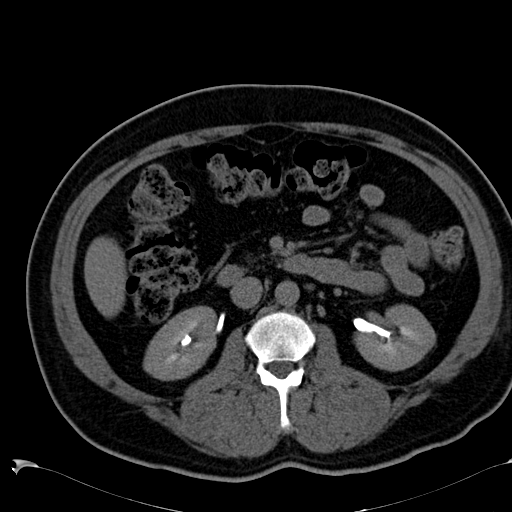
Picture 1: Axial slice of a contrast-enhanced CT (delayed phase), soft-tissue window (W 450, L 110).
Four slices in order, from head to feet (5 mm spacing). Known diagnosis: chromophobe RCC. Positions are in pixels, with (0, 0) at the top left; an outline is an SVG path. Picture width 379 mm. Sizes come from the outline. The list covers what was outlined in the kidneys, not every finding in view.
FINDINGS:
1. Right kidney: 68 × 42 mm; outline M206 306L213 309L217 318L216 346L201 368L186 377L173 380L155 378L143 369V361L150 340L168 319L191 307Z.
2. The picture shows the left kidney, 61 × 50 mm; outline M405 304L418 310L430 322L436 335L434 346L417 363L407 368L390 371L378 368L361 356L356 347L354 333L369 313L376 312L383 316L387 308Z.
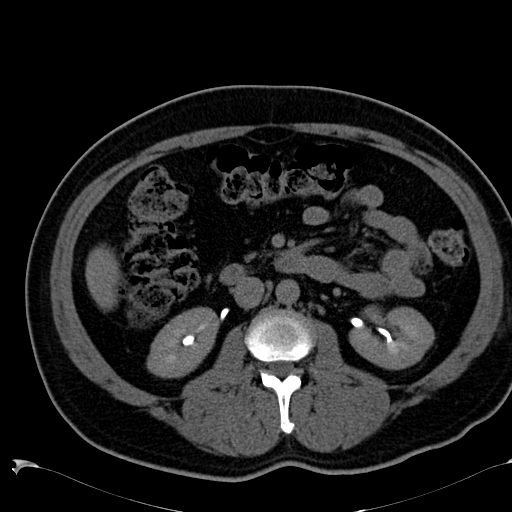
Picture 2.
FINDINGS:
1. The right kidney is seen (66 × 39 mm); outline M206 307L214 310L219 321L212 349L196 369L180 377L169 378L155 375L147 369L146 364L151 343L164 324L192 308Z.
2. The picture shows the left kidney, 64 × 47 mm; outline M375 305L385 313L402 306L414 309L424 315L434 330L435 337L431 346L419 361L401 369H387L369 361L355 351L349 337L353 327L359 323L364 308Z.
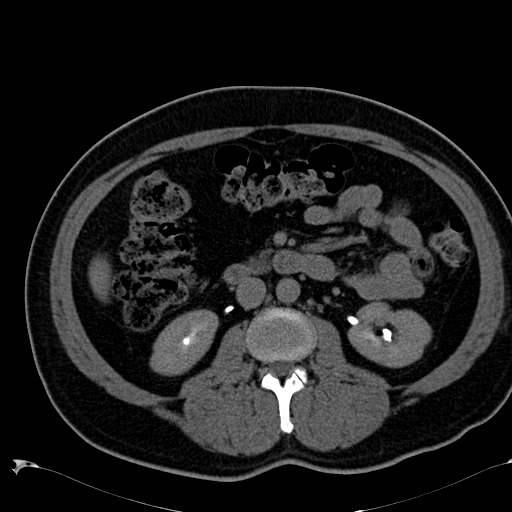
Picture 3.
FINDINGS:
1. The right kidney is seen (63 mm in long axis); outline M201 309L210 310L217 315L218 324L210 346L195 364L174 375H164L151 369L153 344L171 320L186 312Z.
2. The picture shows the left kidney, 63 mm in long axis; outline M376 301L385 302L394 311L411 310L428 322L432 331L431 339L420 357L400 367L382 365L361 354L349 339L348 331L357 322V311Z.
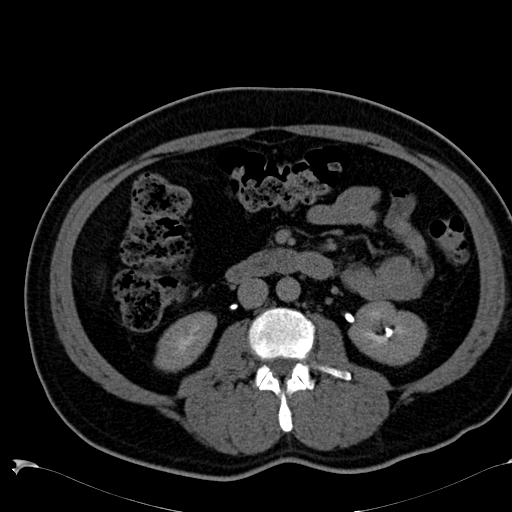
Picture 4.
FINDINGS:
1. The picture shows the right kidney, 58 mm in long axis; outline M199 311L216 316V326L212 336L196 361L175 372L155 367L154 359L157 343L170 324Z.
2. The left kidney is seen (59 mm in long axis); outline M383 300L397 309L416 314L427 328V337L419 355L404 364L390 365L359 351L348 332L362 306Z.